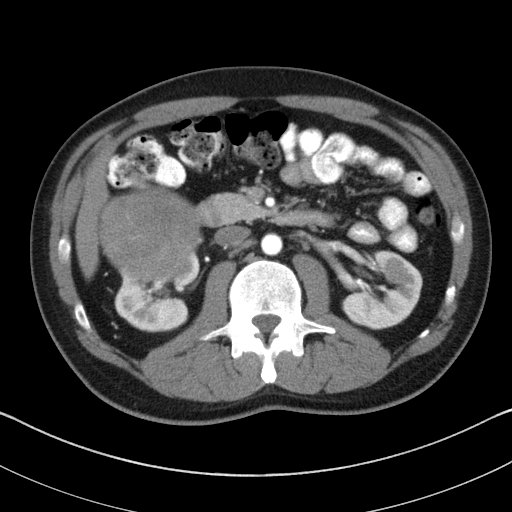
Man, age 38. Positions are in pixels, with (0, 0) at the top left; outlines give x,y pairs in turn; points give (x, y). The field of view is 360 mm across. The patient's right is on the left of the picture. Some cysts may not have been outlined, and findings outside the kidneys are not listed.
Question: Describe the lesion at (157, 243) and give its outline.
Answer: Mass in the right kidney, 75 × 69 mm; outline (160,187,185,198,194,207,199,219,202,241,179,275,163,281,135,281,119,273,103,253,99,235,100,214,113,197).
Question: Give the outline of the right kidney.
Answer: Outline (195,253,199,267,193,288,180,293,174,291,172,284,166,286,172,295,185,302,188,314,185,322,171,330,151,332,138,329,117,313,114,302,122,284,120,274,135,282,163,282,180,275).
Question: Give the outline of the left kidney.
Answer: Outline (387,251,412,263,420,274,421,287,417,302,410,314,393,325,374,329,351,321,344,313,342,301,350,292,348,286,353,278,361,277,379,298,383,297,384,287,394,287,373,265,374,252), 60 × 50 mm.
Tissue diagnosis of the mass in the right kidney: chromophobe RCC.
Contrast-enhanced CT (arterial phase), axial slice, soft-tissue window.